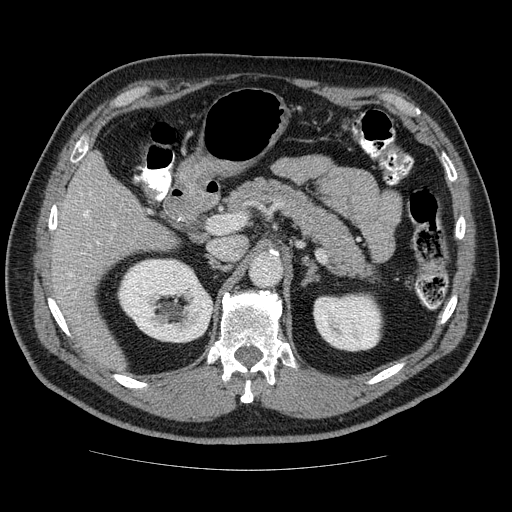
Picture 1: Contrast-enhanced CT (venous phase), axial slice, soft-tissue window.
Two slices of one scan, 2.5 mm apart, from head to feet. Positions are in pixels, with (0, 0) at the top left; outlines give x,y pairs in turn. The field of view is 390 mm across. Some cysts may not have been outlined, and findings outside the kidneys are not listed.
The picture shows the right kidney, 76 mm in long axis; outline (146,259,175,259,190,266,212,300,210,319,204,334,188,342,173,343,160,341,142,332,123,311,117,296,120,282,130,266). The left kidney is seen (58 × 49 mm); outline (369,293,378,305,382,317,378,342,369,349,358,351,342,350,330,345,315,325,313,307,315,300,324,295).
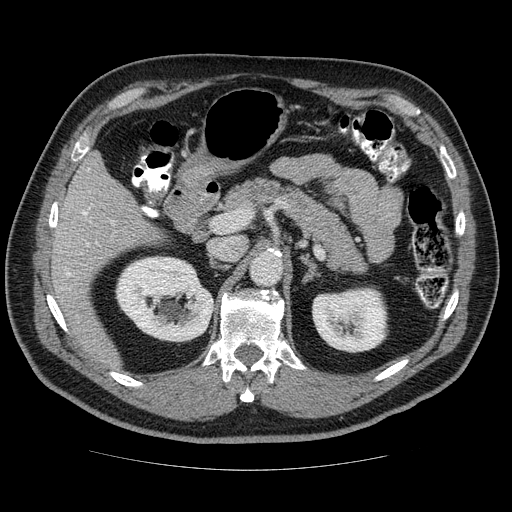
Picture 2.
The right kidney is seen (79 × 63 mm); outline (153,256,173,257,190,264,201,285,209,290,213,299,206,331,183,342,163,341,143,332,121,309,116,298,117,281,124,268,136,260). The picture shows the left kidney, 62 mm in long axis; outline (354,288,375,288,381,294,386,311,385,338,376,347,364,351,345,351,329,346,318,334,313,321,312,305,316,295).